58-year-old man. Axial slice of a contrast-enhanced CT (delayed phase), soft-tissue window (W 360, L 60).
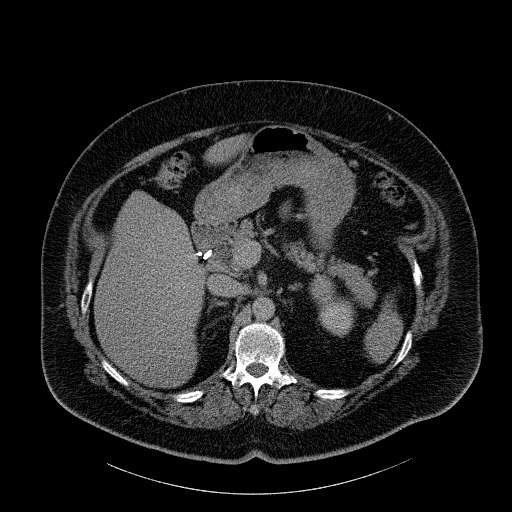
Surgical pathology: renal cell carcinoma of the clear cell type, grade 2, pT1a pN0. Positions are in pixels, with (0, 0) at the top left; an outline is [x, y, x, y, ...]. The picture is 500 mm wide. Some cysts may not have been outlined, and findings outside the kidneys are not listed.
The picture shows a mass in the upper pole of the left kidney, 35 × 26 mm, about 40 HU; outline [318, 274, 326, 276, 332, 280, 334, 284, 337, 296, 339, 297, 339, 299, 331, 306, 327, 307, 323, 309, 318, 309, 316, 303, 313, 301, 310, 294, 308, 288, 314, 276]. The picture shows the left kidney, 40 mm in long axis, averaging 65 HU; outline [340, 297, 350, 300, 355, 311, 352, 328, 349, 333, 342, 337, 334, 335, 320, 325, 318, 319, 319, 310, 332, 306].